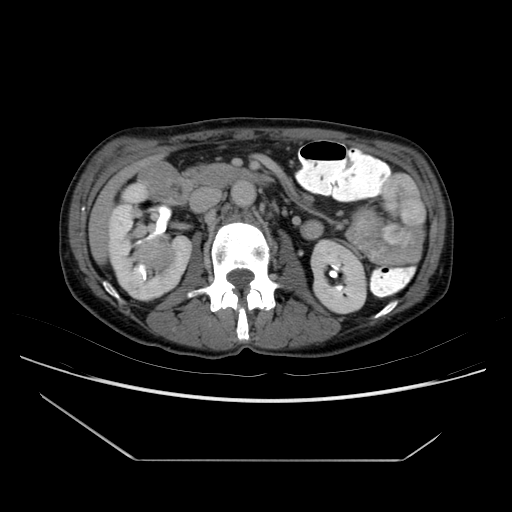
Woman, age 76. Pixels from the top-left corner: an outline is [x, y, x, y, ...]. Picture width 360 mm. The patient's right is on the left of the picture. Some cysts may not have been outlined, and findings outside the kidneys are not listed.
- Right kidney: outline [135, 181, 143, 183, 147, 199, 140, 207, 153, 209, 159, 230, 164, 228, 173, 236, 176, 234, 186, 236, 191, 244, 185, 271, 177, 286, 149, 301, 132, 298, 120, 287, 109, 256, 108, 223, 120, 193, 128, 184]
- Outer part of the mass in the right kidney: 30 mm in long axis; outline [164, 237, 173, 245, 175, 250, 175, 259, 172, 266, 163, 271, 149, 270, 136, 259, 135, 251, 136, 245, 147, 239]
- Left kidney: 55 × 39 mm; outline [321, 240, 331, 240, 346, 247, 362, 264, 366, 280, 365, 301, 361, 307, 349, 313, 336, 313, 328, 308, 314, 291, 310, 259, 316, 244]
Contrast-enhanced CT, axial slice, soft-tissue window (W 450, L 110).